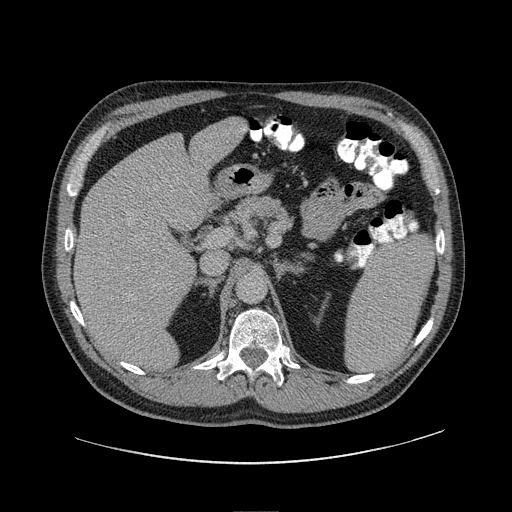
Picture 1: Axial slice of a contrast-enhanced CT (delayed phase), soft-tissue window (W 400, L 50).
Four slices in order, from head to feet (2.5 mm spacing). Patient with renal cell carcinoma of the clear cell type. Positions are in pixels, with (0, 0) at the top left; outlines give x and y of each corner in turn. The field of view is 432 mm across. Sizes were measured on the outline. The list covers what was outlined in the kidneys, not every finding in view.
Left kidney: <outline>324 301 325 302 325 306 323 309 322 313 321 314 320 309</outline>.
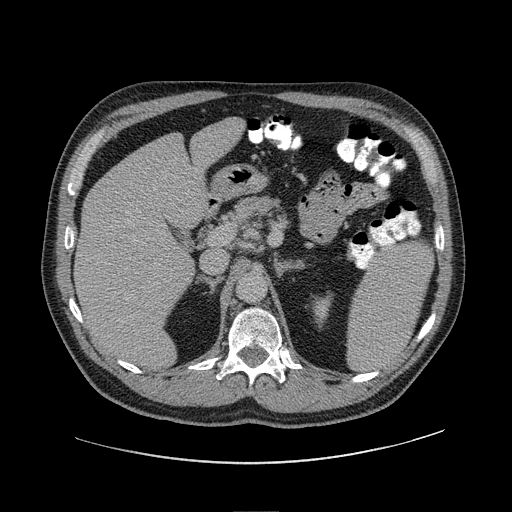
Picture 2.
The picture shows the left kidney, 30 × 17 mm; <outline>327 293 331 293 332 298 328 315 322 326 319 326 315 321 311 302 314 296 323 297</outline>.
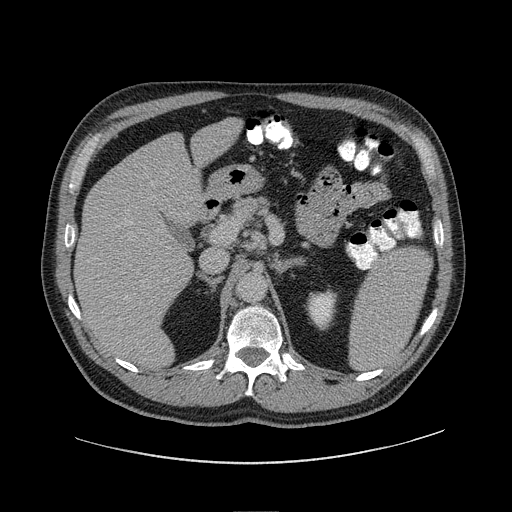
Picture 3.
The picture shows the left kidney, 35 × 26 mm; <outline>331 290 337 294 336 311 331 325 322 330 310 320 306 305 310 292</outline>.
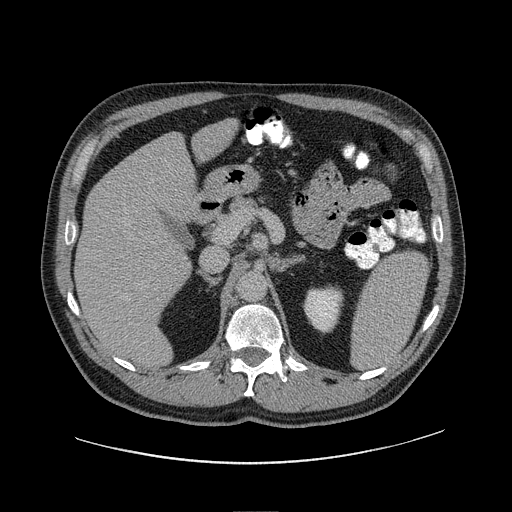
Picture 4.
The left kidney is seen (40 mm in long axis); <outline>331 286 341 290 343 299 338 322 331 331 323 332 316 329 308 322 303 304 308 289</outline>.